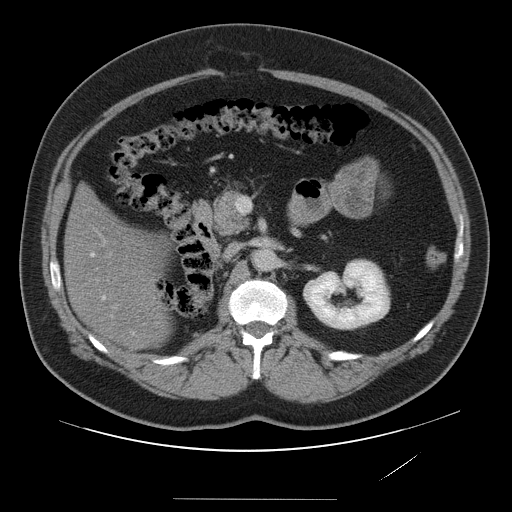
Contrast-enhanced CT, axial slice, soft-tissue window (W 400, L 40).
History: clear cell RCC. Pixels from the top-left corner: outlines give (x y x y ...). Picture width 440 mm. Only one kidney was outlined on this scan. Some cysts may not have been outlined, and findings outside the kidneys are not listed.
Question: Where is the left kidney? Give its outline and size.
Answer: Outline (355 258 365 258 380 266 390 294 387 314 376 321 350 330 323 324 314 316 303 297 306 282 324 271 334 271 341 275 347 262), 76 × 63 mm.